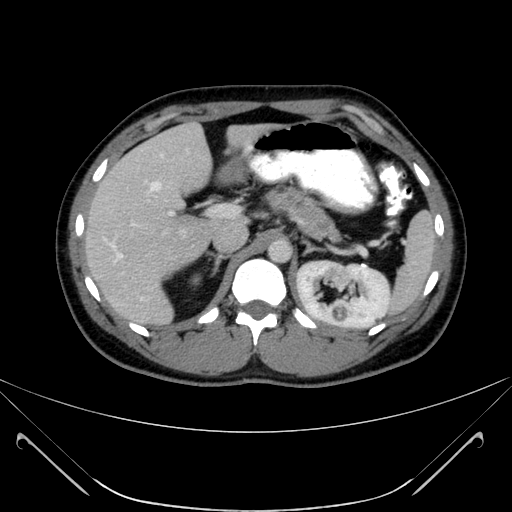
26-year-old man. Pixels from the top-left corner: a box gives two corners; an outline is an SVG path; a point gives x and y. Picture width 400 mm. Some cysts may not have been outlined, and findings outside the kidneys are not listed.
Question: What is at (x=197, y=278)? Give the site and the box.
Answer: Right kidney, 6 × 4 mm; box x1=193 y1=276 x2=198 y2=283.
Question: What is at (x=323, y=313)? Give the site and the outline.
Answer: Left kidney, 77 × 54 mm; outline M327 260L343 265L364 264L378 271L389 285L390 300L385 315L365 328L340 326L314 319L301 304L297 288L299 269L307 262Z.
Contrast-enhanced CT (venous phase), axial slice, soft-tissue window (W 360, L 60).